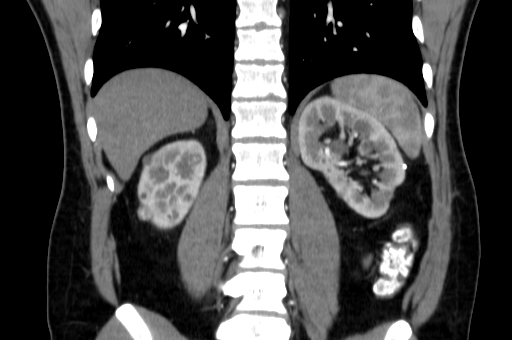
TECHNIQUE: Contrast-enhanced CT (arterial phase), coronal reformat, soft-tissue window (W 350, L 50).
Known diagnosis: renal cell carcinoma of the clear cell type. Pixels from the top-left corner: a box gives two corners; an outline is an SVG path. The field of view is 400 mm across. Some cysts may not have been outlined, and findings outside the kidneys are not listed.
FINDINGS:
1. Edge of the right renal mass: 9 × 8 mm; box x1=143 y1=155 x2=152 y2=164.
2. The picture shows the right kidney, 76 mm in long axis; outline M196 139L204 148L206 163L197 195L180 223L168 229H160L150 221L154 213L150 207L139 206L137 186L143 165L152 164L151 153L167 143Z.
3. Left kidney (part 1 of 2): outline M329 96L365 111L394 138L405 165V173L384 214L376 218L358 214L337 195L321 171L303 164L298 128L301 112L311 101Z.
4. Left kidney (part 2 of 2): 4 × 3 mm; box x1=362 y1=171 x2=367 y2=174.